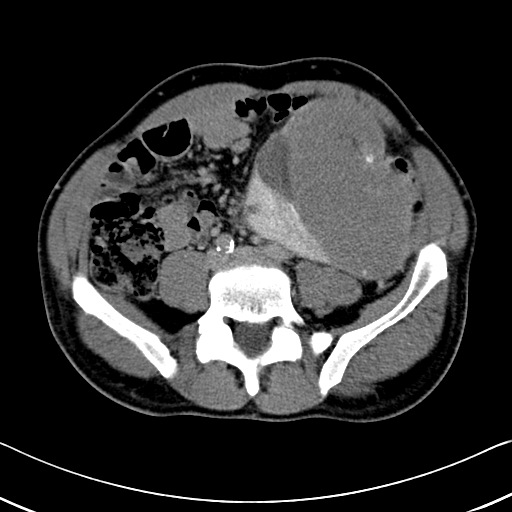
TECHNIQUE: Delayed-phase CT, axial slice, soft-tissue window (W 300, L 70).
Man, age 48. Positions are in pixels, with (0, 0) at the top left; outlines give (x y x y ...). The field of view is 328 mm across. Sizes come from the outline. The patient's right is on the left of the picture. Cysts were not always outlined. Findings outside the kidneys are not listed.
FINDINGS:
1. The picture shows the left kidney, mean 125 HU; outline (253 168 263 185 292 209 305 237 324 262 302 258 278 243 263 239 252 231 243 210 246 189).
2. The picture shows a mass in the left kidney, 12.6 cm in long axis, about 55 HU; outline (312 98 344 99 361 105 371 112 383 131 385 163 393 171 403 173 415 190 416 198 412 205 410 234 411 253 403 271 390 278 362 280 325 262 305 237 292 209 263 185 254 169 256 153 270 133 286 122 290 113).
IMPRESSION: Pathology of the mass in the left kidney: papillary renal cell carcinoma.